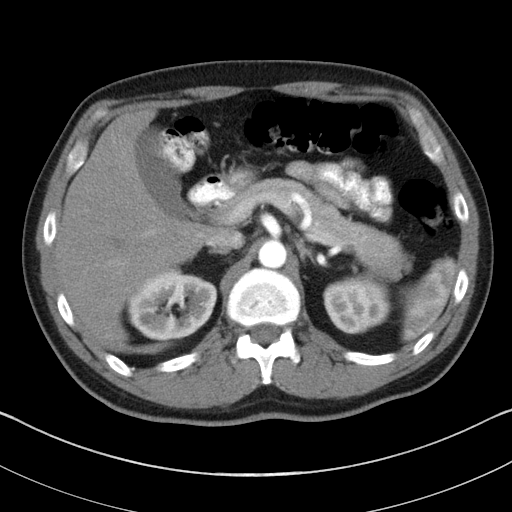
Contrast-enhanced CT (arterial phase), axial slice, soft-tissue window (W 400, L 50).
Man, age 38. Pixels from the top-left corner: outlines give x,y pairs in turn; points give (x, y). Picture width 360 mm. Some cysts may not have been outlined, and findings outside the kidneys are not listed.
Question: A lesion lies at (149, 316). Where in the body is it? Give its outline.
Answer: Right renal cyst, 11 × 9 mm; outline (145,311,150,312,153,315,153,320,147,324,142,324,139,319,142,312).
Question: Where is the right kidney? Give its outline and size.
Answer: Outline (180,271,202,278,214,285,217,297,209,318,187,336,162,340,150,338,136,329,129,320,127,310,132,295,147,278,161,272), 65 mm in long axis.
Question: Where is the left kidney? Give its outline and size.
Answer: Outline (350,277,364,277,384,286,389,304,386,318,363,332,348,333,340,330,328,316,323,294,327,285), 48 × 42 mm, mean 115 HU.